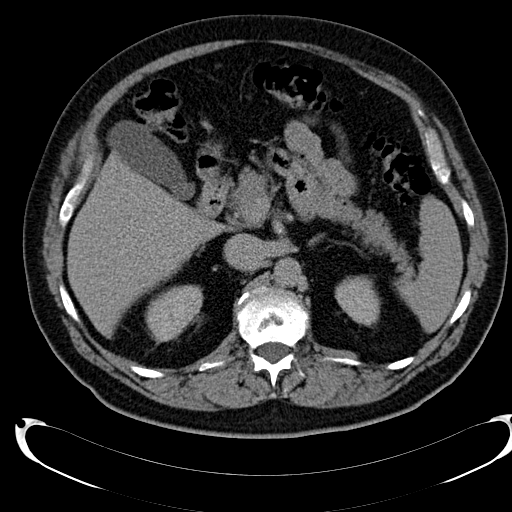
Picture 1: Delayed-phase CT, axial slice, soft-tissue window (W 360, L 60).
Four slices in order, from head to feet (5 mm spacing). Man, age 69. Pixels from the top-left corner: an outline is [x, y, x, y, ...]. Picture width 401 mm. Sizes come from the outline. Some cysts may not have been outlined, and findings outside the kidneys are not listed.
FINDINGS:
1. The picture shows the right kidney, 55 × 36 mm, averaging 80 HU; outline [175, 285, 199, 286, 203, 299, 194, 320, 177, 338, 157, 342, 151, 336, 145, 317, 150, 300].
2. Left kidney: 44 mm in long axis, about 80 HU; outline [363, 275, 372, 280, 380, 303, 378, 319, 372, 326, 354, 321, 342, 310, 334, 296, 335, 287, 347, 277].
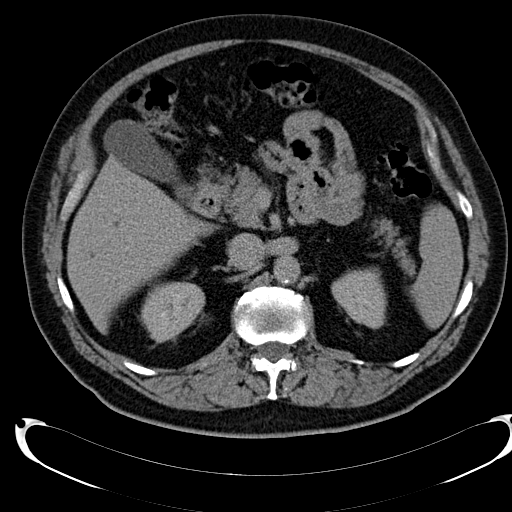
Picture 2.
FINDINGS:
1. The right kidney is seen (56 mm in long axis, mean 80 HU); outline [183, 281, 194, 283, 204, 292, 205, 298, 201, 313, 191, 325, 175, 339, 160, 343, 155, 342, 140, 320, 141, 307, 148, 290, 156, 283].
2. The left kidney is seen (53 mm in long axis, about 80 HU); outline [369, 267, 379, 269, 387, 302, 383, 326, 374, 328, 355, 322, 333, 297, 331, 284, 347, 271].
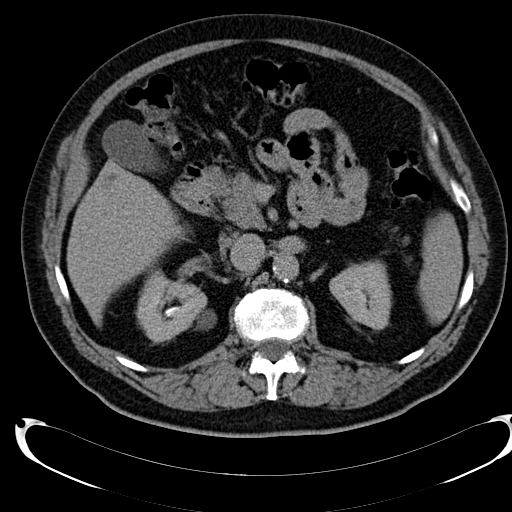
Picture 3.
FINDINGS:
1. The right kidney is seen (60 × 52 mm, averaging 80 HU); outline [161, 269, 172, 281, 177, 280, 178, 272, 182, 272, 186, 275, 186, 282, 200, 287, 206, 296, 207, 303, 196, 313, 191, 327, 168, 341, 154, 343, 147, 337, 137, 321, 139, 293, 147, 276, 153, 270].
2. The picture shows the left kidney, 58 × 48 mm, mean 80 HU; outline [378, 260, 385, 265, 391, 291, 391, 305, 388, 324, 385, 327, 374, 329, 352, 321, 344, 307, 332, 295, 329, 288, 330, 280, 351, 264].
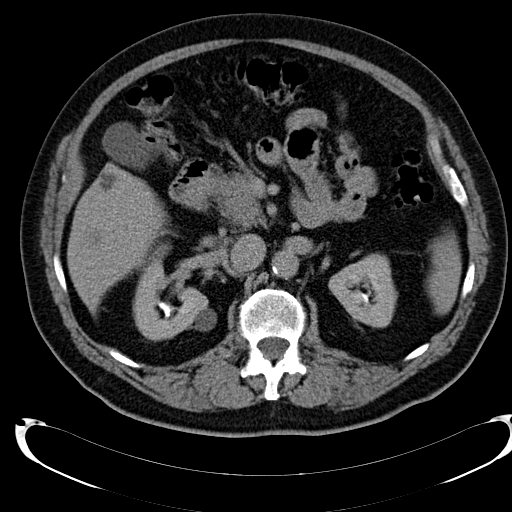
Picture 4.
FINDINGS:
1. The picture shows the right kidney, mean 80 HU; outline [166, 244, 169, 249, 162, 260, 165, 274, 169, 275, 180, 263, 190, 275, 184, 281, 185, 286, 198, 289, 207, 298, 207, 307, 196, 312, 193, 327, 171, 338, 155, 341, 147, 339, 136, 326, 132, 304, 143, 267, 155, 248].
2. The picture shows the left kidney, 59 × 52 mm, about 80 HU; outline [373, 253, 384, 255, 389, 260, 397, 293, 393, 316, 385, 327, 373, 327, 353, 320, 328, 286, 333, 274].